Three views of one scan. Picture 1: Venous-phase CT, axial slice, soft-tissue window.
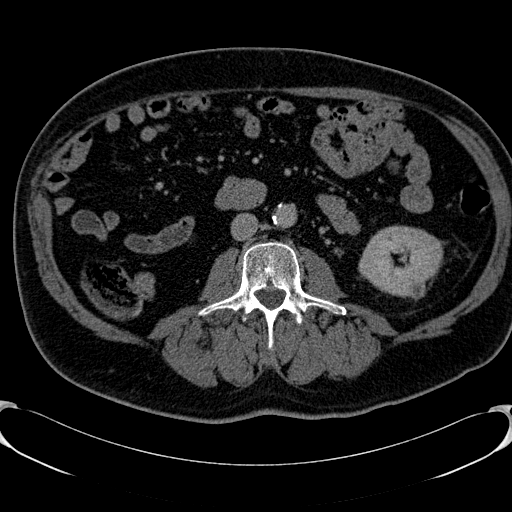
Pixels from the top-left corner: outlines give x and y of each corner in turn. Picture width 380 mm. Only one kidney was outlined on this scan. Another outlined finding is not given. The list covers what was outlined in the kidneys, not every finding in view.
- Left kidney: 65 × 55 mm; <outline>388 226 420 228 438 238 442 245 442 263 438 273 424 285 419 280 411 281 407 286 410 297 379 290 361 277 358 269 370 237</outline>
- Left renal mass: 14 mm in long axis; <outline>412 281 419 281 423 284 425 290 422 297 414 298 409 295 408 286</outline>
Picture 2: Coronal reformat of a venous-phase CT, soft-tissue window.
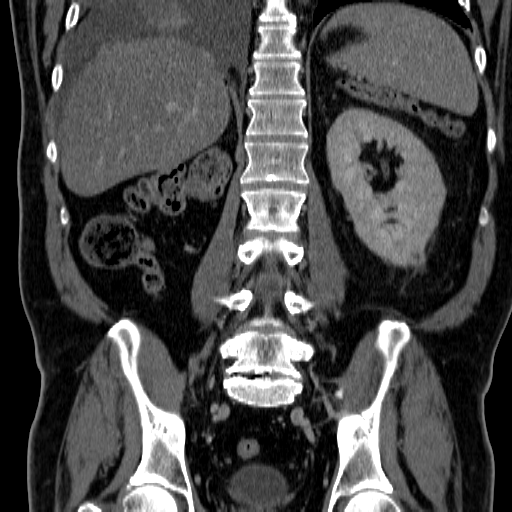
- Left renal mass: 15 mm in long axis; <outline>409 251 421 251 425 256 424 264 420 266 410 266 408 259</outline>
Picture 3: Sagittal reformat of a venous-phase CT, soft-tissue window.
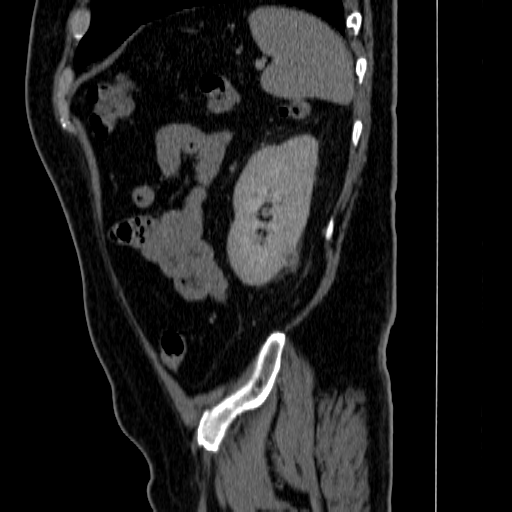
- Left renal mass: 14 mm in long axis; <outline>284 251 295 251 298 254 297 263 292 268 285 266 281 255</outline>
Whole left renal mass: 14 × 13 mm across and 14 mm from top to bottom; volume about 1.3 mL.